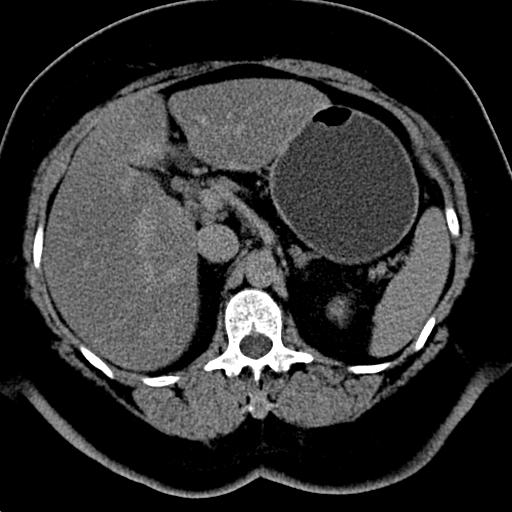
Picture 1: Axial slice of a contrast-enhanced CT (delayed phase), soft-tissue window (W 300, L 70).
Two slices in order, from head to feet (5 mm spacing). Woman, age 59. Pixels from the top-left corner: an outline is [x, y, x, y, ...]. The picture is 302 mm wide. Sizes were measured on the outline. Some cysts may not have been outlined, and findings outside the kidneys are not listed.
- Left kidney: 18 × 15 mm; outline [337, 296, 349, 297, 350, 300, 349, 307, 351, 312, 342, 326, 335, 320, 330, 319, 327, 315, 328, 302, 333, 297]
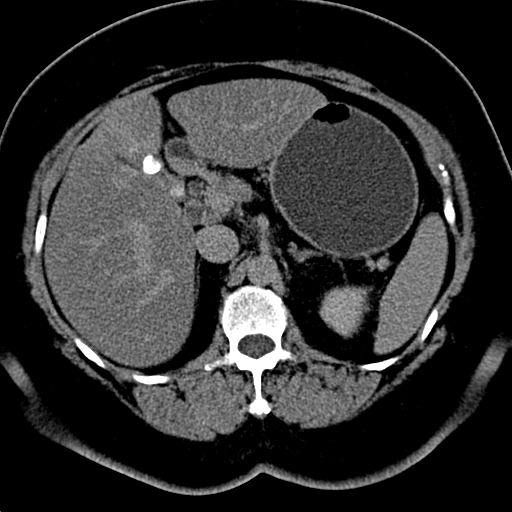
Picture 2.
- Left kidney: 35 × 31 mm; outline [344, 285, 370, 287, 370, 308, 365, 314, 360, 329, 352, 336, 339, 335, 320, 317, 319, 307, 324, 291]